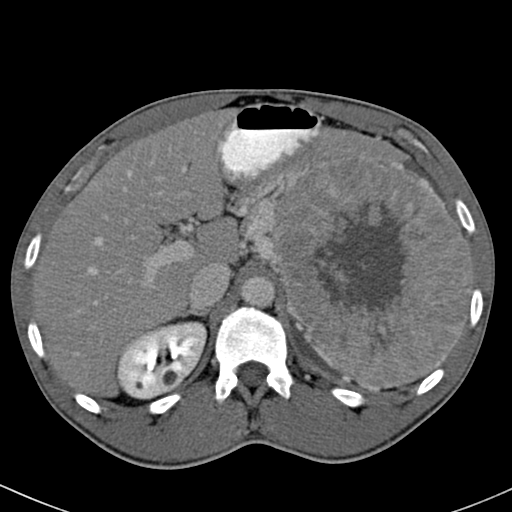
Picture 1: Contrast-enhanced CT, axial slice, soft-tissue window (W 450, L 110).
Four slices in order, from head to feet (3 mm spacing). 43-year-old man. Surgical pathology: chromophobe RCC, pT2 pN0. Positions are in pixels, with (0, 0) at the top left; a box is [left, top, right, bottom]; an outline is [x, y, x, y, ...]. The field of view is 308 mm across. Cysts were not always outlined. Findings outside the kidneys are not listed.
[{"finding": "right kidney", "details": "63 × 39 mm", "outline": "[180, 322, 198, 322, 203, 324, 206, 330, 206, 342, 196, 368, 177, 388, 149, 399, 131, 397, 122, 390, 117, 378, 117, 366, 127, 344, 138, 336, 164, 325]"}, {"finding": "cyst in the upper pole of the right kidney", "details": "11 × 10 mm, mean 10 HU", "outline": "[169, 369, 176, 371, 177, 374, 176, 382, 172, 385, 166, 385, 162, 382, 162, 376, 164, 371]"}, {"finding": "region outlined for the mass in the left kidney", "outline": "[358, 157, 400, 164, 405, 170, 432, 188, 468, 243, 473, 281, 466, 304, 463, 333, 443, 362, 413, 382, 400, 387, 370, 390, 341, 377, 314, 353, 305, 339, 301, 327, 289, 312, 284, 285, 270, 261, 273, 203, 288, 183, 303, 176, 319, 161]"}]
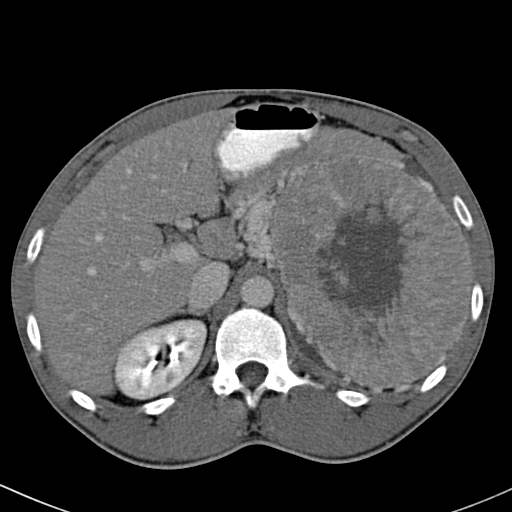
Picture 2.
[{"finding": "right kidney", "details": "66 × 40 mm", "outline": "[196, 319, 205, 324, 206, 340, 200, 360, 176, 388, 147, 399, 127, 397, 118, 389, 115, 379, 118, 350, 132, 336, 174, 320]"}, {"finding": "outer part of the cyst in the upper pole of the right kidney", "details": "7 × 5 mm", "box": "[166, 371, 173, 382]"}, {"finding": "region outlined for the mass in the left kidney", "outline": "[351, 154, 372, 161, 397, 163, 404, 171, 422, 179, 432, 188, 458, 224, 468, 244, 471, 280, 463, 331, 444, 360, 422, 378, 400, 387, 379, 390, 350, 382, 323, 363, 316, 350, 307, 342, 301, 329, 289, 316, 287, 294, 270, 258, 270, 215, 278, 193, 315, 162]"}]
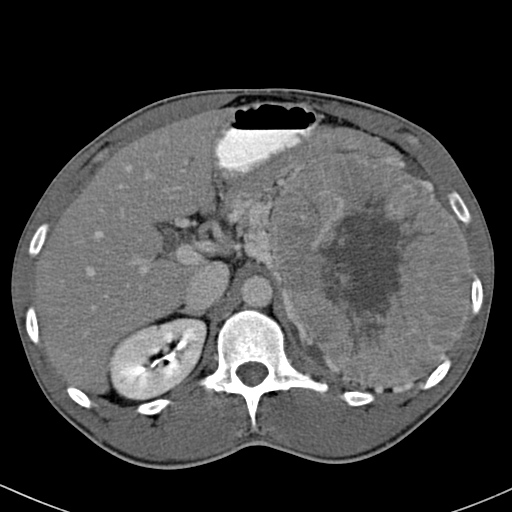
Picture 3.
[{"finding": "right kidney", "details": "68 × 42 mm", "outline": "[180, 318, 197, 319, 205, 323, 206, 338, 200, 359, 181, 383, 157, 397, 143, 400, 125, 398, 113, 388, 110, 376, 113, 350, 128, 335, 149, 325]"}, {"finding": "region outlined for the mass in the left kidney", "outline": "[335, 153, 353, 153, 369, 159, 395, 162, 411, 176, 423, 181, 432, 188, 437, 200, 454, 217, 463, 233, 471, 270, 468, 283, 468, 318, 459, 338, 447, 351, 444, 358, 423, 378, 412, 383, 375, 389, 345, 382, 340, 375, 327, 368, 319, 350, 308, 344, 306, 336, 289, 318, 285, 307, 283, 287, 273, 268, 269, 250, 267, 229, 274, 198, 289, 179, 313, 162]"}]
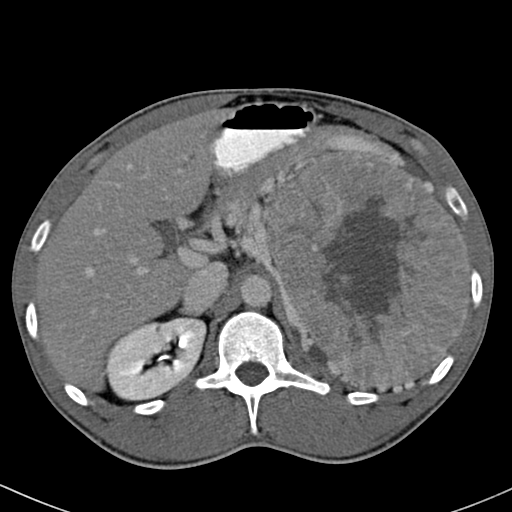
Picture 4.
[{"finding": "right kidney", "details": "70 × 43 mm, averaging 200 HU", "outline": "[179, 317, 200, 319, 205, 323, 206, 335, 200, 357, 190, 374, 158, 397, 144, 400, 126, 400, 113, 392, 106, 373, 107, 356, 113, 344, 122, 335, 148, 323, 167, 322]"}, {"finding": "region outlined for the mass in the left kidney", "outline": "[338, 153, 348, 156, 359, 154, 368, 161, 389, 162, 430, 187, 436, 201, 453, 217, 463, 237, 469, 263, 466, 287, 469, 305, 463, 328, 430, 372, 408, 384, 381, 390, 356, 387, 344, 383, 338, 376, 330, 372, 324, 355, 288, 316, 269, 252, 265, 224, 270, 204, 278, 187, 296, 175, 307, 162, 325, 154]"}]